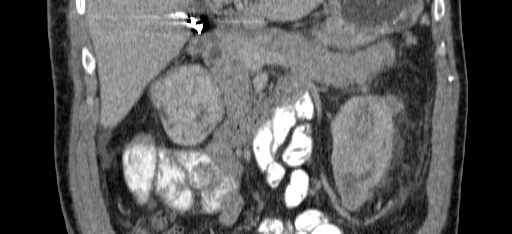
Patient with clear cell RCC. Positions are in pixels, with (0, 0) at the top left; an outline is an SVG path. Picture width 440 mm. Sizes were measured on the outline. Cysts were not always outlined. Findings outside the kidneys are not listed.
- Right renal mass: 7.3 × 6.7 cm; outline M197 63L208 70L221 91L224 113L221 121L200 144L182 146L175 144L168 137L157 110L150 100L148 87L156 77L174 66Z
- Left kidney: 5.6 cm in long axis; outline M371 94L376 96L380 121L379 132L355 135L333 144L331 122L340 106L352 96Z
- Cyst or adjoining cysts in the left kidney: 10.8 × 5.2 cm; outline M386 94L398 96L403 102L404 110L394 117V150L387 166L386 181L381 186L374 187L358 210H348L340 202L331 160L333 145L355 136L379 132L381 121L377 96Z
Contrast-enhanced CT, coronal reformat, soft-tissue window.